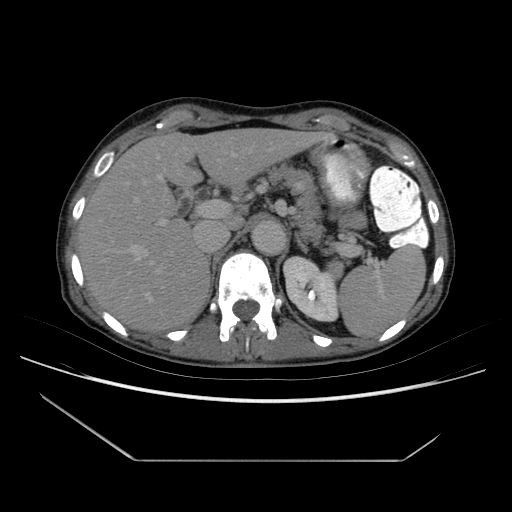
Picture 1: Axial slice of a contrast-enhanced CT, soft-tissue window (W 450, L 110).
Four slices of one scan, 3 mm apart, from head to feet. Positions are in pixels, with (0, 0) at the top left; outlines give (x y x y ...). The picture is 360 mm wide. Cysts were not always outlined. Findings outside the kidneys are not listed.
The left kidney is seen (5.5 cm in long axis, averaging 180 HU); outline (293 256 305 258 331 275 336 290 337 316 335 320 323 321 308 317 290 301 283 270 288 258).
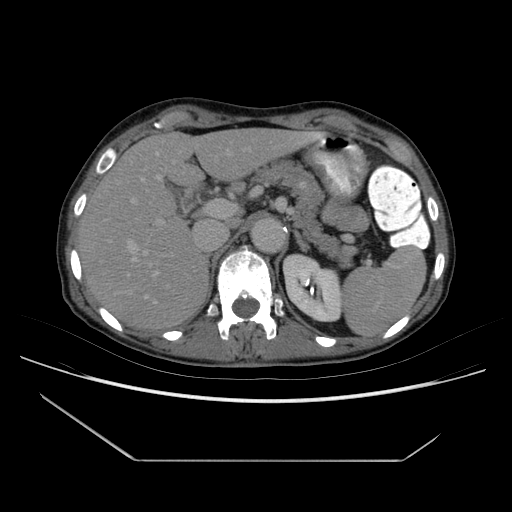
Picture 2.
The left kidney is seen (5.7 × 3.7 cm, averaging 175 HU); outline (294 254 306 256 316 260 321 268 332 270 336 273 340 294 340 313 336 320 322 321 314 319 290 300 283 270 283 262 287 256).
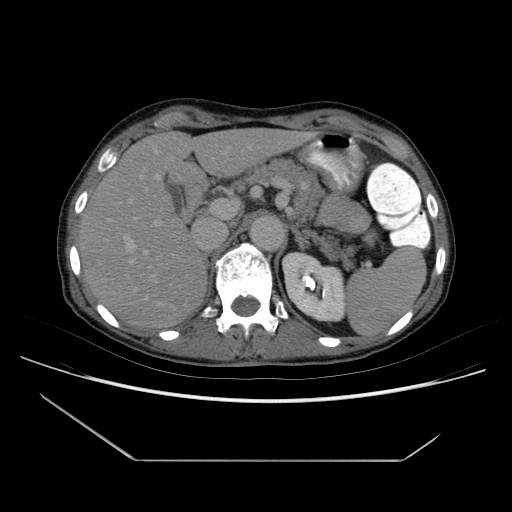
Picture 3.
The picture shows the left kidney, 6.0 × 4.0 cm, mean 185 HU; outline (303 253 316 258 322 266 333 267 340 271 343 314 340 320 318 320 305 314 292 302 287 293 282 264 287 254).
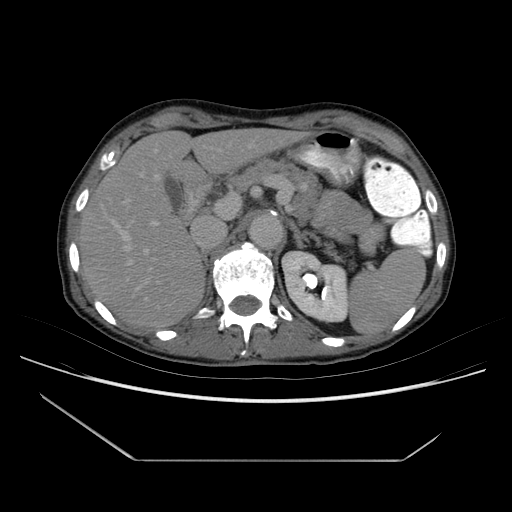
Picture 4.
Left kidney: 6.2 cm in long axis, about 205 HU; outline (305 252 315 256 323 266 332 264 343 269 346 276 346 318 339 321 319 320 305 314 292 302 286 288 282 267 285 253).